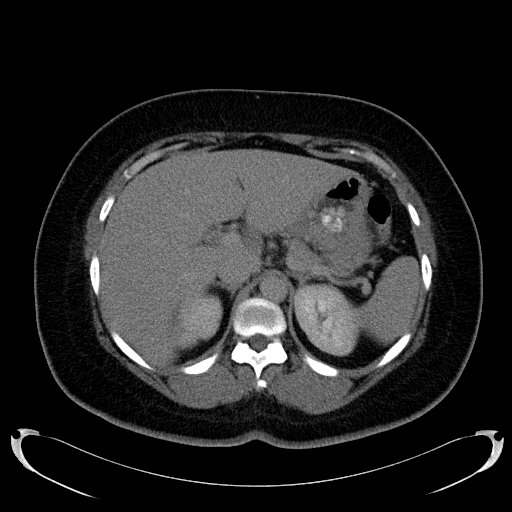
Axial slice of a contrast-enhanced CT, soft-tissue window.
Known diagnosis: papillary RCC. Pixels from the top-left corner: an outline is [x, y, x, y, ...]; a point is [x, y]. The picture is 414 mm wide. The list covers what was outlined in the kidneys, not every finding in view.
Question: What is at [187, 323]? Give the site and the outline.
Answer: Right kidney, 5.2 × 3.4 cm; outline [206, 293, 217, 295, 221, 301, 222, 315, 215, 334, 189, 349, 181, 349, 176, 344, 180, 309, 197, 296].
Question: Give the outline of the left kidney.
Answer: Outline [327, 283, 339, 288, 351, 301, 359, 328, 359, 336, 352, 352, 341, 356, 321, 351, 307, 339, 294, 312, 296, 288, 306, 284], 6.8 cm in long axis.